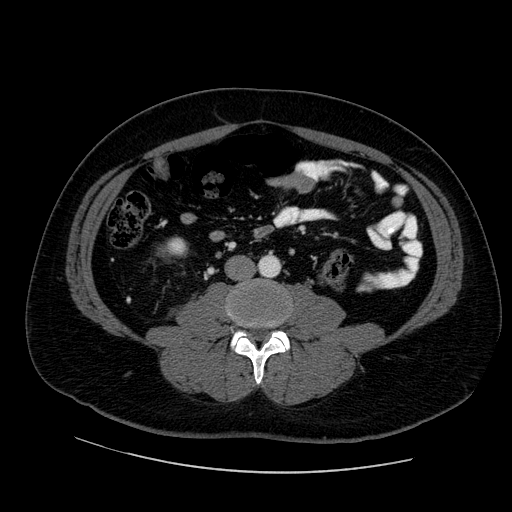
Contrast-enhanced CT, axial slice, soft-tissue window.
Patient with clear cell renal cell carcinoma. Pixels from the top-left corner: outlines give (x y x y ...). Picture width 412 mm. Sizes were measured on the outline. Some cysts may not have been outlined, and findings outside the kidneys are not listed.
The right kidney is seen (28 × 18 mm); outline (173 236 183 238 188 244 187 253 181 256 162 257 156 254 158 244).